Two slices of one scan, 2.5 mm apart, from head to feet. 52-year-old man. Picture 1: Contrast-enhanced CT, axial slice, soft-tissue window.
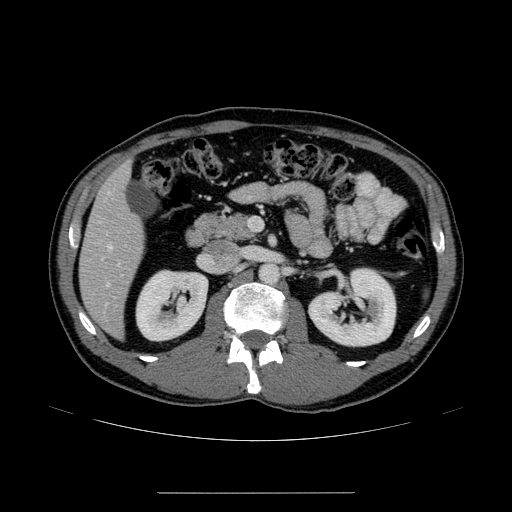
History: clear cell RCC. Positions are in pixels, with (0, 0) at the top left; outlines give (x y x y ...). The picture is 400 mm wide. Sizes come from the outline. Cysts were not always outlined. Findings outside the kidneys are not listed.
The picture shows the right kidney, 68 × 51 mm; outline (164 269 196 272 205 276 208 286 204 308 196 323 179 336 163 341 151 341 142 336 135 320 135 305 143 285 150 276). The picture shows the left kidney, 70 × 62 mm; outline (356 268 370 268 389 282 394 292 394 327 386 340 376 344 351 347 339 344 326 337 313 323 308 314 309 303 327 291 339 289 345 294 343 287 350 271).
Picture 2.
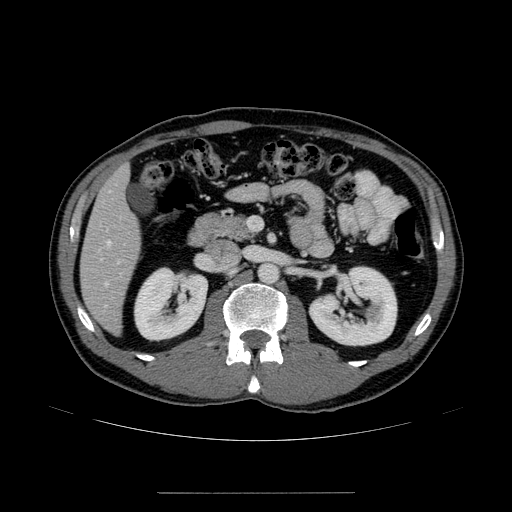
Right kidney: 68 × 52 mm; outline (163 267 176 273 196 273 204 276 207 290 204 307 196 323 179 335 167 339 150 340 140 335 134 322 133 309 138 291 147 276). The left kidney is seen (70 × 62 mm); outline (358 266 370 267 390 282 396 297 396 322 391 334 384 340 365 346 350 346 325 336 313 323 308 310 312 300 334 292 349 269).